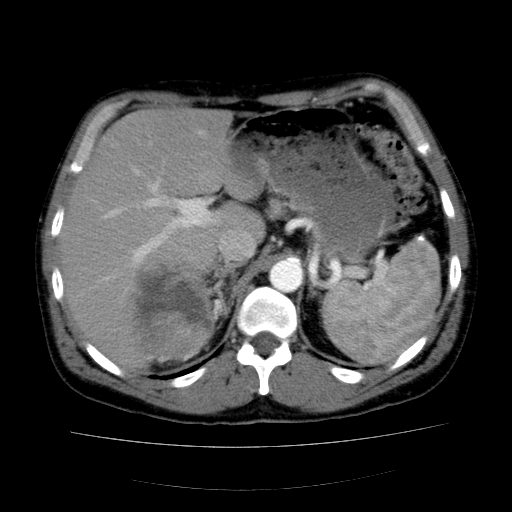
Contrast-enhanced CT, axial slice, soft-tissue window (W 300, L 70).
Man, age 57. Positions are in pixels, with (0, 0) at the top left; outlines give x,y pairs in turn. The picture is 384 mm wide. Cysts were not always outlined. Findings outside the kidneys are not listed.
A right renal mass is seen (8.3 cm in long axis, mean 55 HU); outline (149,257,169,265,187,264,207,275,215,319,213,332,197,355,182,362,161,363,150,358,133,331,134,311,130,286,134,271).
Tissue diagnosis of the right renal mass: chromophobe RCC.